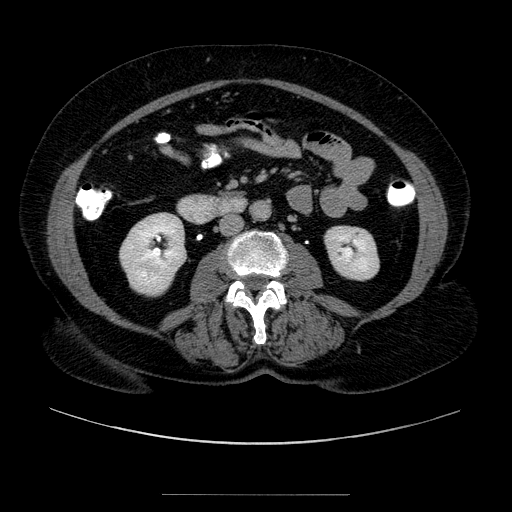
Picture 1: Delayed-phase CT, axial slice, soft-tissue window (W 400, L 90).
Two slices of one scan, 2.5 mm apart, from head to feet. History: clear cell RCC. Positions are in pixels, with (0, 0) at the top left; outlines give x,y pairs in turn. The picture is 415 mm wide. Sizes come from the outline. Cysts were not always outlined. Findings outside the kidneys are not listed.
The right kidney is seen (71 × 54 mm); outline (167,212,178,217,182,223,186,259,167,291,153,297,146,296,131,289,119,262,119,249,137,221,155,213). Left kidney: 54 mm in long axis; outline (345,225,369,231,377,249,379,266,377,274,364,280,341,276,329,260,324,241,326,230).
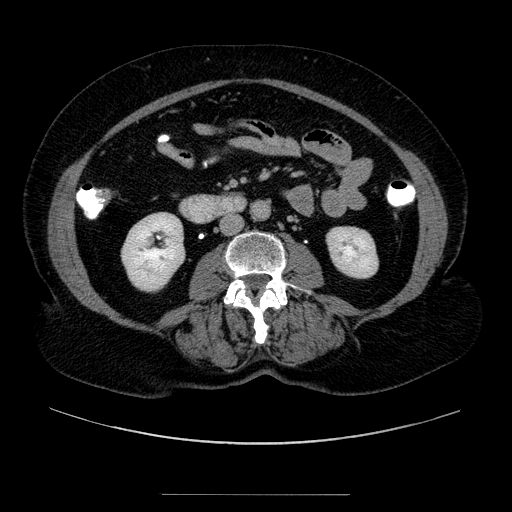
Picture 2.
The picture shows the right kidney, 68 mm in long axis; outline (157,212,170,213,179,217,182,225,185,258,161,290,140,291,131,285,121,262,121,247,131,226,142,217). Left kidney: 52 mm in long axis; outline (339,226,352,226,368,231,376,247,378,265,375,274,369,278,353,278,337,270,331,261,326,241,326,234,329,229).